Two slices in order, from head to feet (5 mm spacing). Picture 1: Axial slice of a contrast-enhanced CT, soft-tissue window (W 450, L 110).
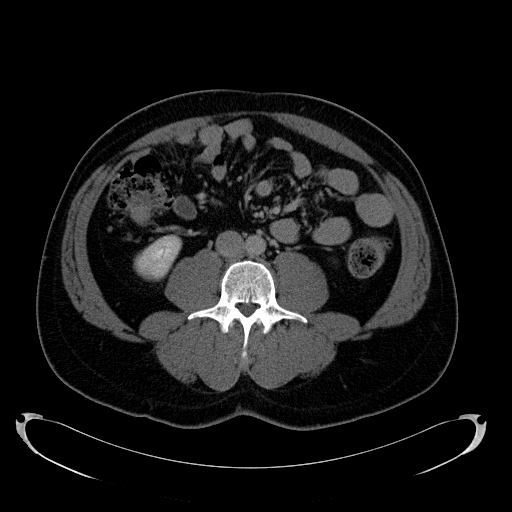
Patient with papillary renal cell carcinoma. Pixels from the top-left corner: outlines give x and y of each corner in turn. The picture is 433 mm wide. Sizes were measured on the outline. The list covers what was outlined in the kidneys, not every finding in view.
- Right kidney: 4.8 × 3.1 cm, averaging 135 HU; <outline>168 234 178 235 182 241 182 246 166 277 158 281 146 280 138 276 133 268 133 259 138 252 161 236</outline>
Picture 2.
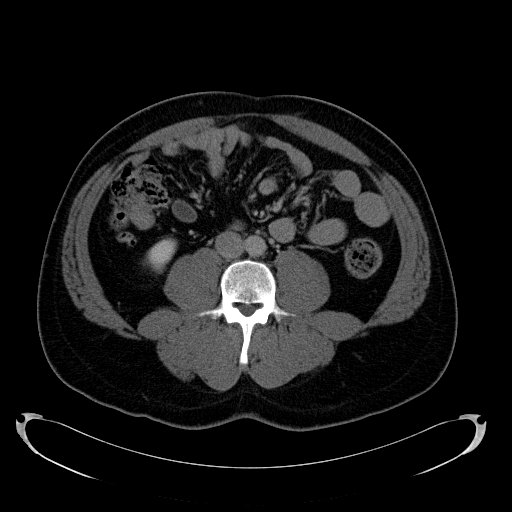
- Right kidney: 3.5 × 2.2 cm; <outline>167 237 173 238 176 240 176 251 167 263 164 270 160 273 157 273 143 264 143 262 146 252 155 242</outline>